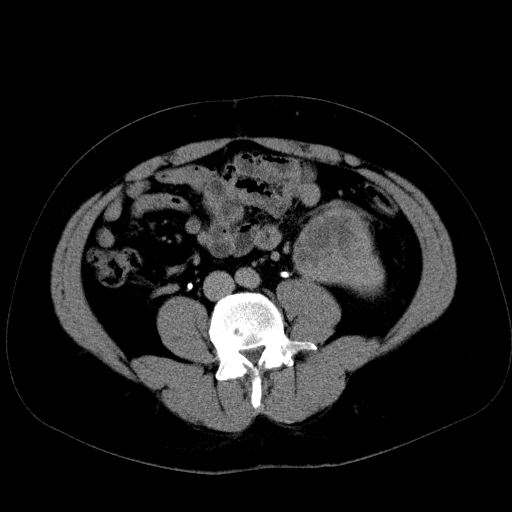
Picture 1: Delayed-phase CT, axial slice, soft-tissue window (W 300, L 70).
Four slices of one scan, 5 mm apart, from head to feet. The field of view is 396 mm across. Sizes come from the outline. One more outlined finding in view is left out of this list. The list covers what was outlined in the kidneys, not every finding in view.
A mass in the left kidney is seen (72 × 67 mm). The left kidney is seen.
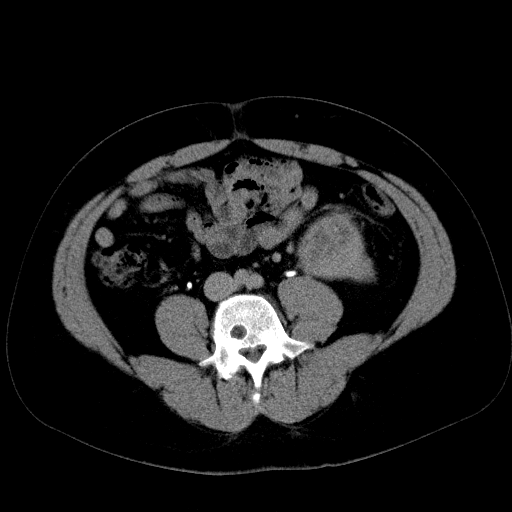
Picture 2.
Mass in the left kidney: 65 mm in long axis.
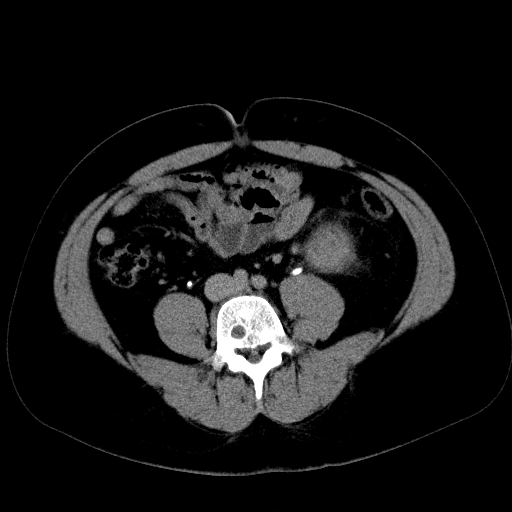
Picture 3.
Edge of the mass in the left kidney: 46 mm in long axis.
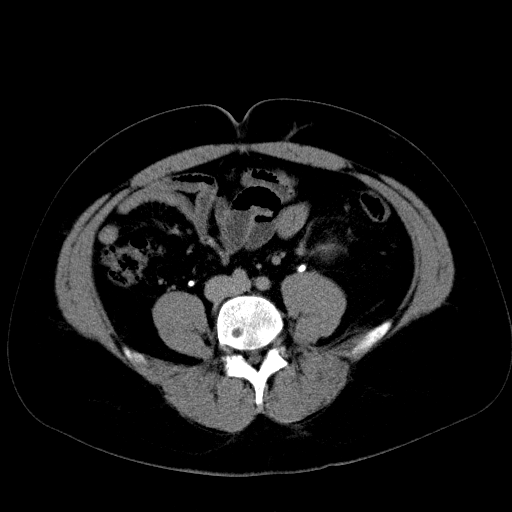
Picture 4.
Edge of the mass in the left kidney: 23 × 15 mm.
Pathology of the mass in the left kidney: clear cell renal cell carcinoma.